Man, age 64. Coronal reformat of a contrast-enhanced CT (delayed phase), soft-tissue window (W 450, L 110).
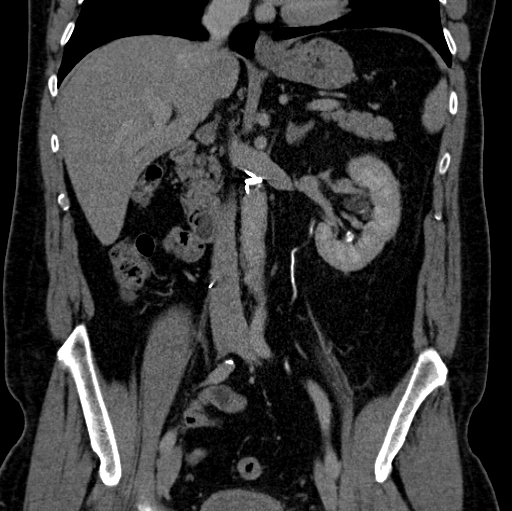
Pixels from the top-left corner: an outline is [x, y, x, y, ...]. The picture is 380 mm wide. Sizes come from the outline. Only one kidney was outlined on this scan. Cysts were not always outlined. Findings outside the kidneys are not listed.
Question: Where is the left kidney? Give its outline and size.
Answer: Outline [371, 155, 387, 164, 398, 182, 399, 221, 394, 235, 386, 241, 381, 252, 359, 270, 346, 273, 330, 265, 318, 253, 314, 230, 317, 222, 322, 221, 324, 209, 330, 205, 334, 215, 340, 219, 345, 229, 356, 235, 360, 233, 360, 230, 342, 217, 341, 211, 348, 213, 359, 222, 364, 223, 367, 220, 363, 219, 361, 213, 346, 208, 345, 199, 350, 194, 335, 190, 340, 179, 349, 177, 347, 168, 351, 158], 9.0 × 5.7 cm.